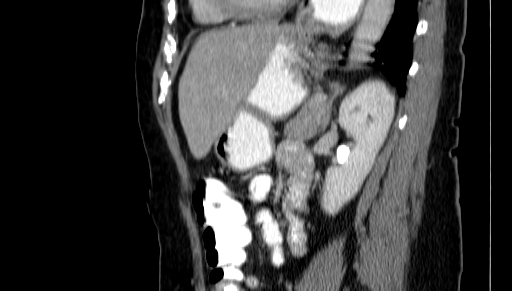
Delayed-phase CT, sagittal reformat, soft-tissue window.
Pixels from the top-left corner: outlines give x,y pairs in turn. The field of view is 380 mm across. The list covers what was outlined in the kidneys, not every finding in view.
- Left kidney: outline (380,79,394,95,392,120,360,189,338,213,331,215,324,212,320,202,326,170,330,166,342,164,351,140,338,120,341,103,364,81)